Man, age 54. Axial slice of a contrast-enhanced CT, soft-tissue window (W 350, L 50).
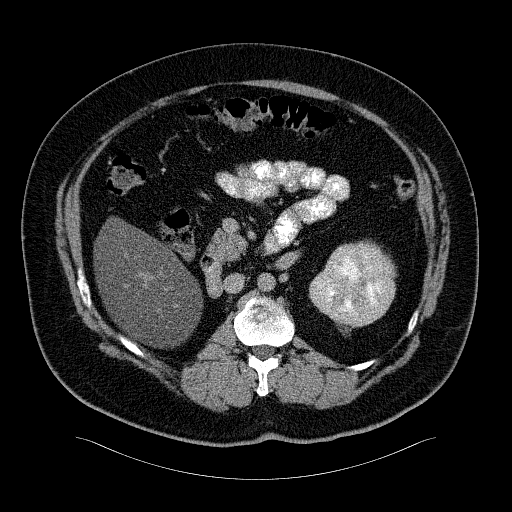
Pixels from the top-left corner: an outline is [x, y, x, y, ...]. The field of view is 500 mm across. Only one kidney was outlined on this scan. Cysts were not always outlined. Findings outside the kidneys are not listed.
Left kidney: 90 mm in long axis; outline [361, 240, 371, 240, 390, 255, 396, 267, 394, 297, 383, 316, 366, 325, 353, 327, 336, 323, 313, 305, 309, 296, 310, 283, 323, 269, 336, 247].